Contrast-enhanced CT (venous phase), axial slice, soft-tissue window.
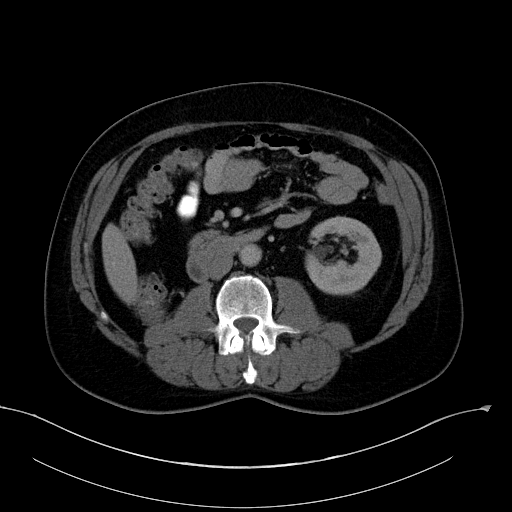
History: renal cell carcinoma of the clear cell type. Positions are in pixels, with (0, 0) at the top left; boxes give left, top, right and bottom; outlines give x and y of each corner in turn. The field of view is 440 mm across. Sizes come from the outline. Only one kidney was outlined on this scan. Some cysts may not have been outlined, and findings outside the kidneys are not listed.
- Left kidney (part 1 of 2): 6.9 × 6.6 cm; <outline>336 216 353 218 366 224 373 233 381 253 379 266 366 285 357 291 342 295 319 290 312 283 305 265 306 251 312 249 309 237 312 228</outline>
- Left kidney (part 2 of 2): 1.1 × 0.7 cm; <box>340 244 348 255</box>